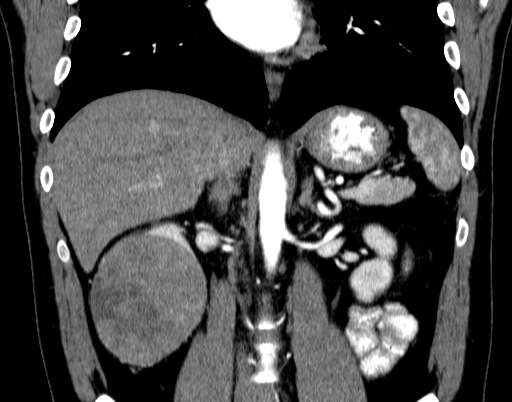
Contrast-enhanced CT (arterial phase), coronal reformat, soft-tissue window (W 300, L 70).
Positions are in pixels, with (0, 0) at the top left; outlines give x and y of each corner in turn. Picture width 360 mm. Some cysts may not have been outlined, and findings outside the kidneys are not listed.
| Finding | Details | Position |
|---|---|---|
| Mass in the right kidney | 9.5 × 8.2 cm | <outline>130 233 170 237 194 254 206 281 204 312 187 340 156 363 142 367 123 363 102 343 90 303 91 280 102 256</outline> |
| Right kidney | – | <outline>156 224 177 224 183 229 183 236 193 253 170 236 153 235 145 232</outline> |
| Left kidney | – | <outline>377 226 393 237 395 241 395 250 389 259 391 274 389 282 370 300 359 299 352 287 351 277 360 264 378 257 377 253 368 245 364 235 367 227</outline> |
Tissue diagnosis of the mass in the right kidney: chromophobe renal cell carcinoma.